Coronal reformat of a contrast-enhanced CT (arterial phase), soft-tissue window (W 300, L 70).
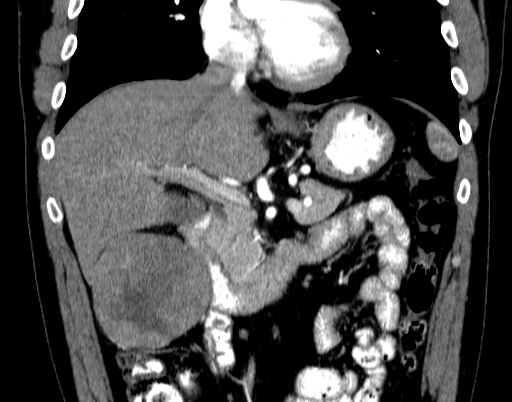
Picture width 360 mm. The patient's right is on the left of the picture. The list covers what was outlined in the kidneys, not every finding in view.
FINDINGS: The picture shows a right renal mass, 89 × 84 mm, mean 50 HU.
IMPRESSION: The right renal mass proved to be chromophobe renal cell carcinoma.